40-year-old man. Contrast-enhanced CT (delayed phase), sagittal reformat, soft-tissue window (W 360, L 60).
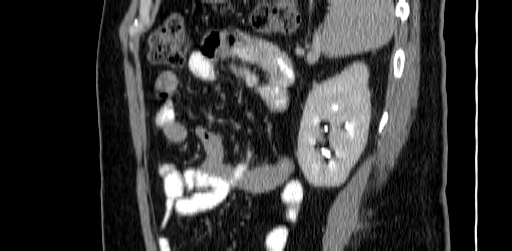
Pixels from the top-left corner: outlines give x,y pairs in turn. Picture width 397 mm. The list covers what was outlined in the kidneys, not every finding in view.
[{"finding": "left kidney", "details": "105 mm in long axis, averaging 130 HU", "outline": "(355,61,362,61,369,72,370,117,366,144,344,182,338,186,313,186,304,175,297,156,300,122,313,84,338,73)"}]